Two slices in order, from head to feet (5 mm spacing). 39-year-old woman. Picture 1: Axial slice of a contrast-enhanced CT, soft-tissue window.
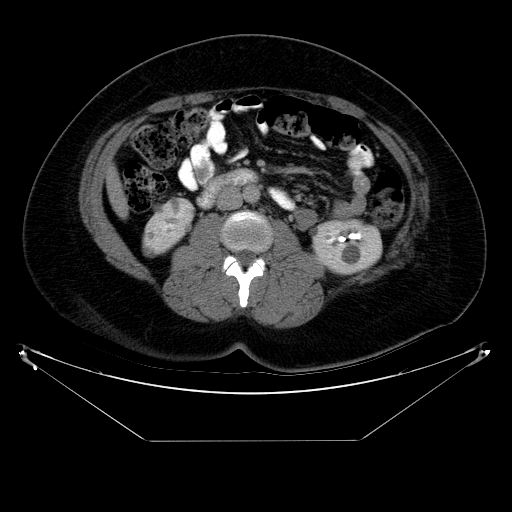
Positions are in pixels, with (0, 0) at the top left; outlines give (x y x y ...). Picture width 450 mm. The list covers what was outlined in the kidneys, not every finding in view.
The picture shows the right kidney, 53 × 33 mm; outline (180 203 184 204 192 215 189 229 174 247 164 253 155 255 148 253 143 247 143 234 149 220 157 211 168 204). The left kidney is seen (64 mm in long axis); outline (335 219 361 219 374 225 381 237 381 257 366 269 348 275 335 274 318 262 313 252 312 237 317 235 318 225).
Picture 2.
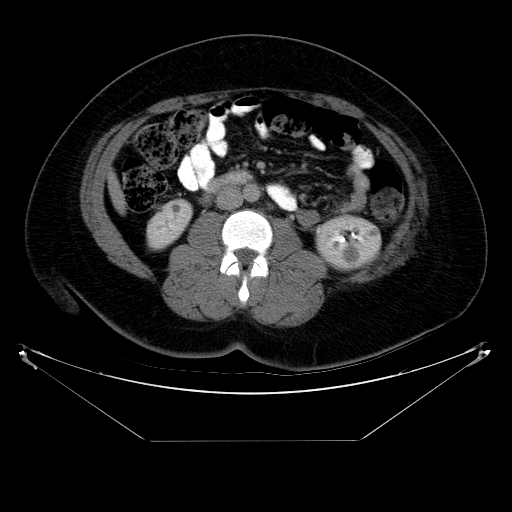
The picture shows the right kidney, 47 × 29 mm; outline (166 207 184 207 189 213 189 221 177 240 160 250 149 248 146 240 146 231 149 220). The left kidney is seen (59 mm in long axis); outline (349 214 366 219 379 230 371 230 369 234 375 236 380 232 381 247 375 258 369 263 353 270 338 270 329 266 318 253 316 237 319 225 335 217).